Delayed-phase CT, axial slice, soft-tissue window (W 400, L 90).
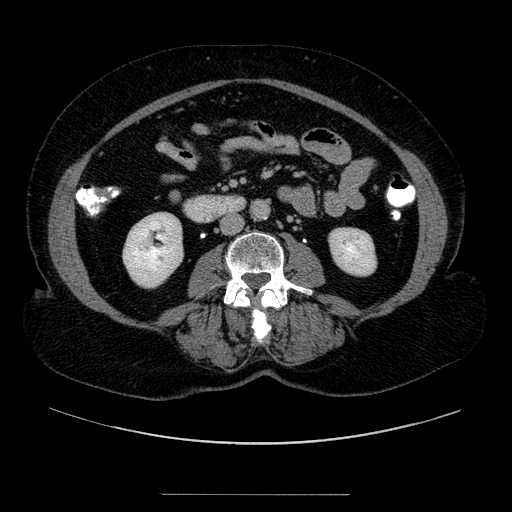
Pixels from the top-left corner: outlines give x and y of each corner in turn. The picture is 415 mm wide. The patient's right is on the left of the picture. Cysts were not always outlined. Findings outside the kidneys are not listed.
- Right kidney: 66 × 50 mm, about 180 HU; <outline>155 212 166 212 179 219 183 258 164 283 154 289 143 289 131 280 123 264 123 245 134 223</outline>
- Left kidney: 49 × 37 mm, averaging 175 HU; <outline>340 227 351 227 368 232 373 241 377 258 375 272 366 277 357 277 341 271 334 264 329 251 328 236 330 230</outline>